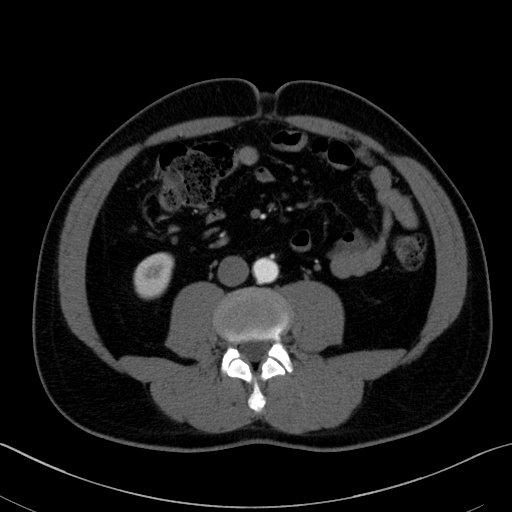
Picture 1: Axial slice of a contrast-enhanced CT, soft-tissue window.
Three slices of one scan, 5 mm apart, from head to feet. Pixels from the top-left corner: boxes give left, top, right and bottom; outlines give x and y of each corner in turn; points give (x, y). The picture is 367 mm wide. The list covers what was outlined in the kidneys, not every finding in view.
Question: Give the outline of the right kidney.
Answer: <outline>157 252 171 254 174 258 174 266 170 281 165 290 158 297 146 299 140 297 135 291 133 282 133 274 137 265 144 257</outline>, 3.8 × 2.7 cm.
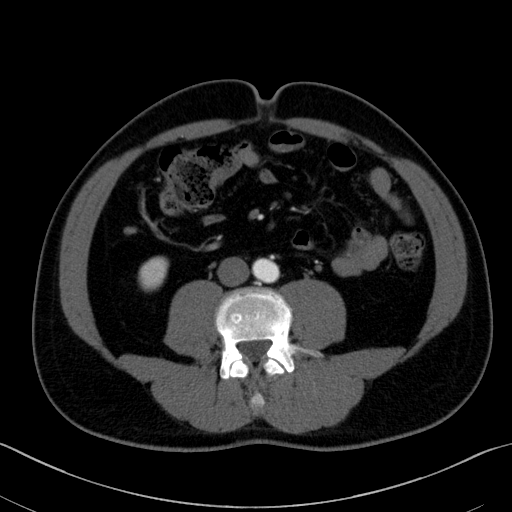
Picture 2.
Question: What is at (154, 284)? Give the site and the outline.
Answer: Right kidney, 3.0 × 2.1 cm; <outline>161 255 165 256 168 261 168 267 162 286 157 290 151 292 143 291 139 287 137 280 139 266 153 256</outline>.
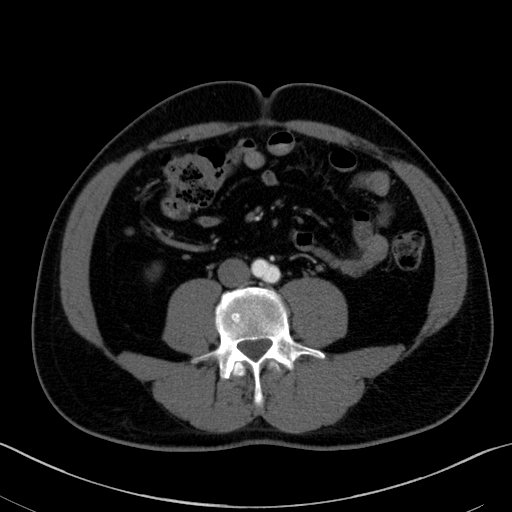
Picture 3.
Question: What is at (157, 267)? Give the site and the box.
Answer: Right kidney; <box>149 265 159 277</box>.